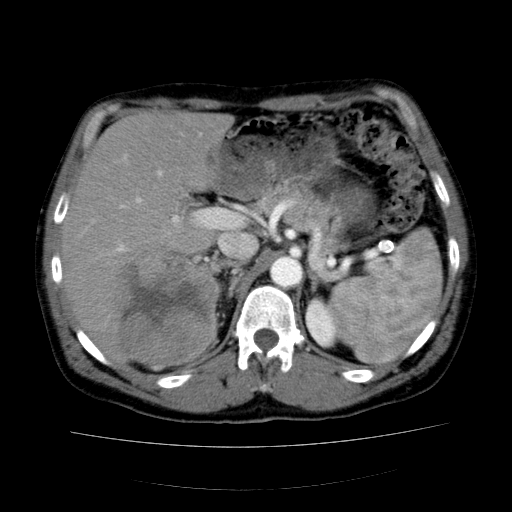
Contrast-enhanced CT, axial slice, soft-tissue window (W 300, L 70).
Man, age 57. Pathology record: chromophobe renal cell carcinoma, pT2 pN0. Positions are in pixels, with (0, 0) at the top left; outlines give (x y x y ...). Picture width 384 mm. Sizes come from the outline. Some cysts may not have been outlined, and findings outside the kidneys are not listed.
- Tumor in the right kidney: 93 × 80 mm, mean 60 HU; outline (146 247 162 247 203 260 219 288 215 310 217 331 214 342 200 356 160 370 149 369 129 357 122 348 114 313 114 276 126 256)
- Left kidney: 40 mm in long axis, mean 155 HU; outline (313 298 324 299 336 327 336 341 332 347 319 346 306 326 307 304)